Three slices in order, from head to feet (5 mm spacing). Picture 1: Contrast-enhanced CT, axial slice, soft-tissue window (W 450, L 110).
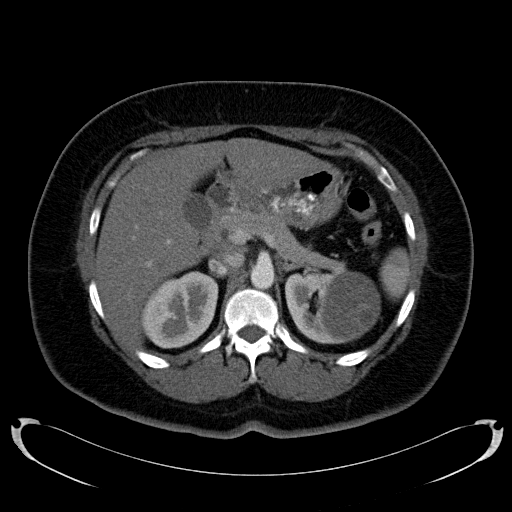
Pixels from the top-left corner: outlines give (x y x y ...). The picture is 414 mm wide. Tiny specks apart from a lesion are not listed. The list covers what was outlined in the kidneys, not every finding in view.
FINDINGS:
1. The right kidney is seen (7.2 × 5.3 cm); outline (192 271 210 276 217 284 218 293 211 323 197 339 175 348 162 348 148 339 141 317 149 295 164 281).
2. The picture shows the left kidney, outline (314 271 338 273 330 279 320 300 318 316 331 338 345 342 320 343 301 334 288 310 285 285 288 276).
3. Left renal mass: 5.8 cm in long axis, averaging 40 HU; outline (346 270 360 273 371 279 377 288 380 301 375 324 358 338 347 341 331 338 319 316 320 300 328 283 334 276).
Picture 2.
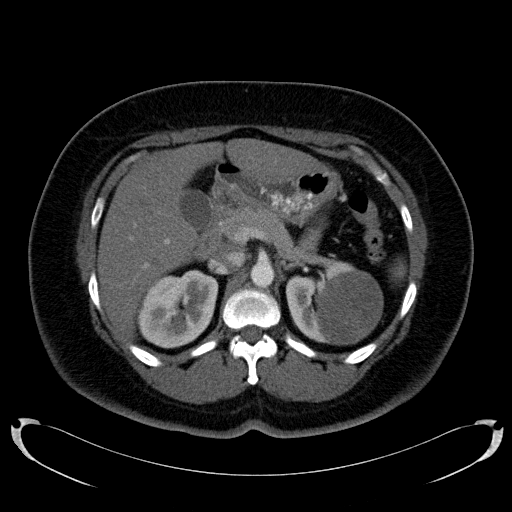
FINDINGS:
1. The picture shows the right kidney, 7.5 × 5.6 cm; outline (189 270 197 270 214 277 218 289 209 324 198 338 177 347 165 348 143 338 138 325 138 313 148 288 160 277 182 276).
2. Left kidney: outline (333 263 350 263 355 268 329 277 312 302 318 331 326 342 310 339 294 325 286 296 288 279 293 276 316 278 317 271 323 270).
3. The picture shows a left renal mass, 6.5 × 5.5 cm, about 40 HU; outline (355 269 363 271 377 282 382 294 382 310 377 324 364 338 354 343 329 343 319 331 315 316 315 298 330 277).
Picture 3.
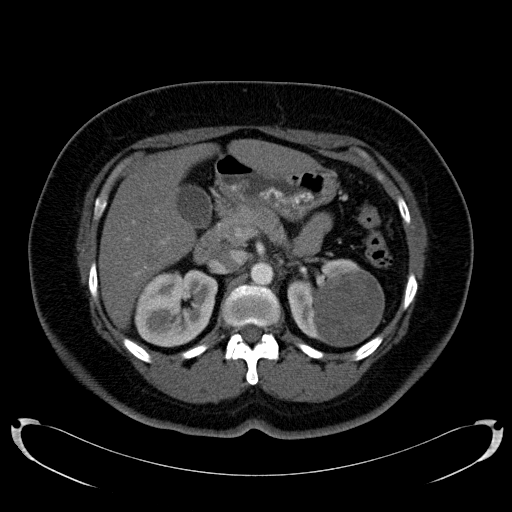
FINDINGS:
1. The right kidney is seen (7.7 cm in long axis); outline (190 270 197 270 215 278 217 290 211 316 207 325 195 338 180 345 166 347 148 342 139 335 135 325 136 303 142 290 155 276 175 271 183 276).
2. The left kidney is seen (averaging 135 HU); outline (336 259 351 260 361 269 329 275 316 289 313 296 313 325 321 340 309 337 302 332 291 314 288 285 307 275 315 287 314 271 319 270 323 263).
3. A left renal mass is seen (6.7 cm in long axis, mean 40 HU); outline (362 269 377 279 382 290 384 306 381 318 374 331 357 343 345 346 331 345 319 338 314 326 314 295 329 276).
IMPRESSION: The left renal mass proved to be papillary renal cell carcinoma.